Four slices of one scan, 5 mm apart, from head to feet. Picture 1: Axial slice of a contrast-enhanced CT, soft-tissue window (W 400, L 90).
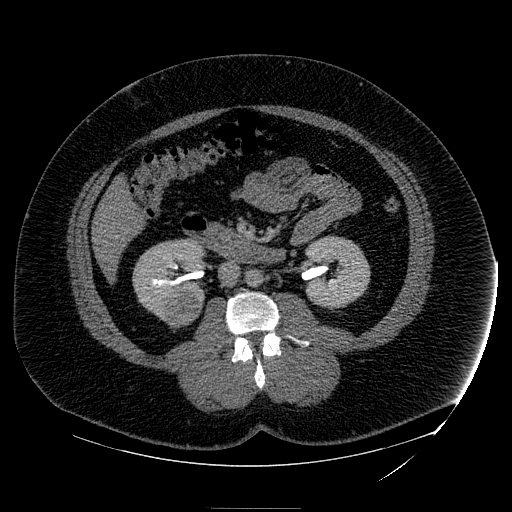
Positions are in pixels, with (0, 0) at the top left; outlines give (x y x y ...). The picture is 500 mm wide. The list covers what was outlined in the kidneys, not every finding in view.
FINDINGS:
1. The right kidney is seen (8.5 × 7.5 cm); outline (176 239 196 241 206 254 203 258 206 267 201 279 204 284 203 302 196 287 191 284 168 290 160 301 162 320 138 302 132 283 135 264 145 250 158 243).
2. A mass in the right kidney is seen (4.6 × 4.0 cm, averaging 80 HU); outline (185 285 191 285 196 288 199 298 203 303 200 313 189 324 176 328 171 327 164 321 161 314 162 298 168 290).
3. Left kidney: 7.3 × 6.7 cm, averaging 140 HU; outline (328 235 344 237 359 245 369 264 369 283 362 296 345 306 333 309 314 304 308 299 305 290 306 281 302 276 303 263 307 258 306 248 313 241).
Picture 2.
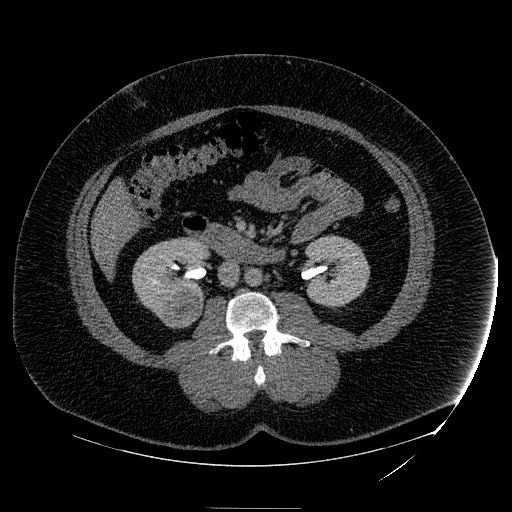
FINDINGS:
1. The right kidney is seen (mean 145 HU); outline (189 237 203 242 210 253 205 260 208 265 206 274 200 284 203 296 192 282 170 283 164 287 157 298 158 317 138 301 131 281 136 260 152 245 172 238).
2. A mass in the right kidney is seen (5.0 × 4.5 cm, about 85 HU); outline (178 281 192 283 198 287 203 297 203 307 200 316 190 326 172 328 166 326 158 315 158 299 164 287).
3. The left kidney is seen (7.2 cm in long axis, averaging 130 HU); outline (331 234 358 244 369 266 369 279 365 290 360 296 343 306 323 306 310 299 307 294 303 266 308 259 305 250 308 244).
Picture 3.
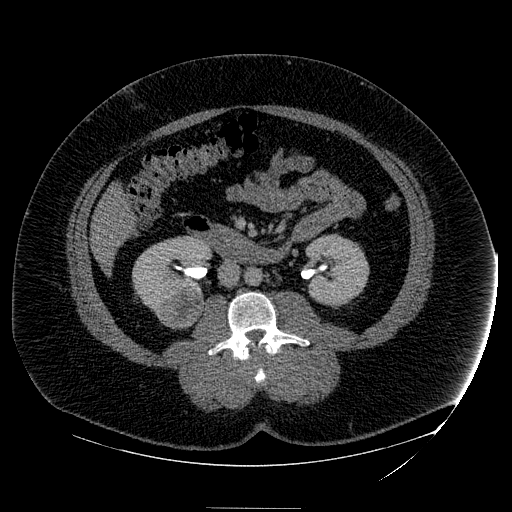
FINDINGS:
1. The picture shows the right kidney, about 155 HU; outline (180 236 194 237 206 242 212 256 207 261 210 265 205 277 199 281 200 287 190 279 173 276 157 291 155 314 135 294 131 272 135 260 147 247).
2. Mass in the right kidney: 5.3 cm in long axis, about 80 HU; outline (173 277 192 281 200 287 203 295 203 310 199 318 192 326 185 329 173 329 161 323 155 313 160 287).
3. The picture shows the left kidney, 7.2 × 6.3 cm, averaging 115 HU; outline (328 234 338 234 359 244 369 266 369 275 362 292 340 306 326 305 310 297 304 267 308 259 305 253 306 246 317 237).
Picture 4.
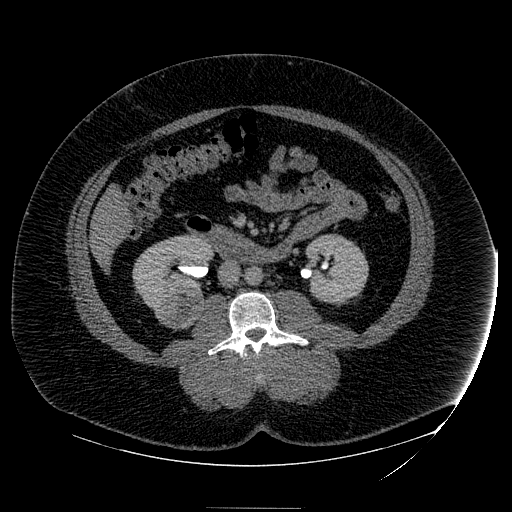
FINDINGS:
1. Right kidney: mean 155 HU; outline (185 234 207 240 213 250 213 257 209 263 206 275 199 280 201 285 188 276 172 273 159 285 153 309 143 302 135 291 132 271 136 258 144 250 168 237).
2. A mass in the right kidney is seen (5.6 × 5.0 cm, mean 80 HU); outline (172 274 190 278 200 285 202 291 203 312 187 329 174 330 161 324 154 313 158 287 163 280).
3. The picture shows the left kidney, 7.1 cm in long axis, averaging 110 HU; outline (323 234 339 234 355 243 364 254 369 268 359 295 341 304 320 301 310 292 310 282 305 267 307 262 305 250 310 242).
IMPRESSION: Pathology of the mass in the right kidney: clear cell renal cell carcinoma.